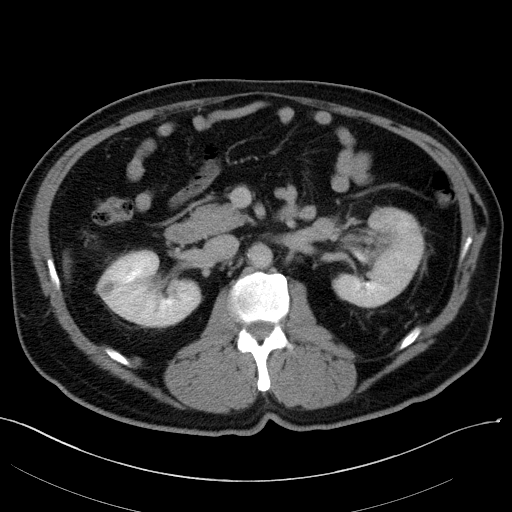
Picture 1: Contrast-enhanced CT (delayed phase), axial slice, soft-tissue window (W 350, L 50).
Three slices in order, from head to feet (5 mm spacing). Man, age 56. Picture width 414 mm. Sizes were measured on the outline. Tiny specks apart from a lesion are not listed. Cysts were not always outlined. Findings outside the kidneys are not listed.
| Finding | Details |
|---|---|
| Right kidney | 86 × 63 mm |
| Left kidney | – |
| Outer part of the left renal mass | 33 mm in long axis |
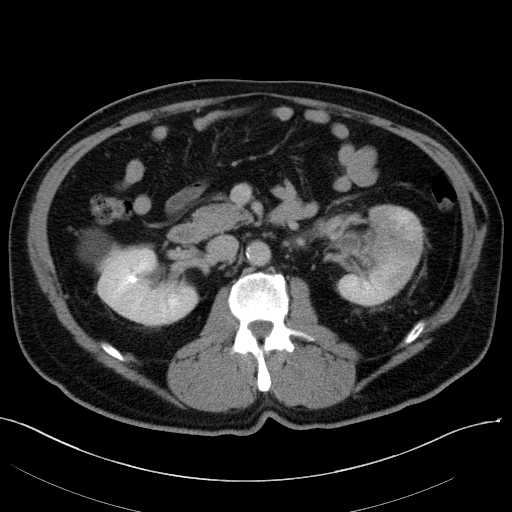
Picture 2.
| Finding | Details |
|---|---|
| Edge of the cyst in the middle part of the right kidney (no. 1) | 33 mm in long axis |
| Right kidney | 87 × 63 mm |
| Left kidney (part 1 of 2) | – |
| Left kidney (part 2 of 2) | – |
| Left renal mass | 79 mm in long axis |
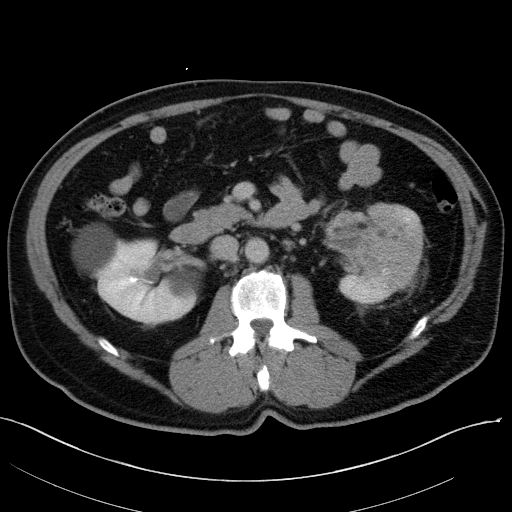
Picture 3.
| Finding | Details |
|---|---|
| Cyst in the middle part of the right kidney (no. 1) | 44 mm in long axis |
| Right kidney | 85 × 69 mm |
| Cyst in the middle part of the right kidney (no. 2) | 31 × 28 mm |
| Left kidney (part 1 of 3) | – |
| Left kidney (part 2 of 3) | – |
| Left kidney (part 3 of 3) | – |
| Left renal mass | 86 mm in long axis |
Tissue diagnosis of the left renal mass: clear cell renal cell carcinoma.